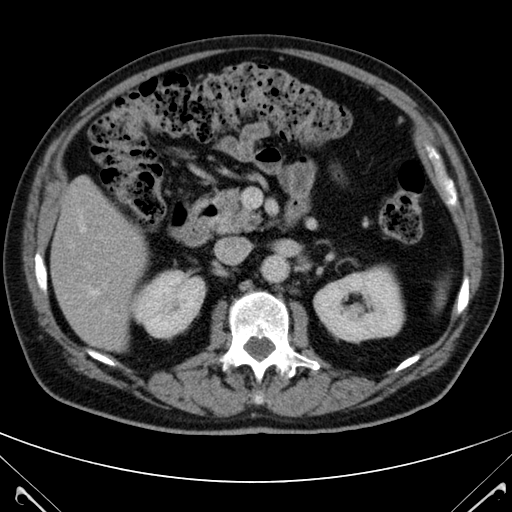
TECHNIQUE: Axial slice of a contrast-enhanced CT (venous phase), soft-tissue window.
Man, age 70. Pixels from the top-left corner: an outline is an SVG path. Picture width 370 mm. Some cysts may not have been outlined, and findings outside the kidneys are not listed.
FINDINGS:
1. The right kidney is seen (5.8 cm in long axis); outline M175 269L201 277L206 285V294L197 317L183 332L169 339L157 338L134 321L132 305L135 295L143 283L156 274Z.
2. The picture shows the left kidney, 6.9 cm in long axis; outline M378 265L390 268L399 283L405 320L400 331L392 336L358 343L332 336L314 310L312 301L314 294L327 283L353 272Z.